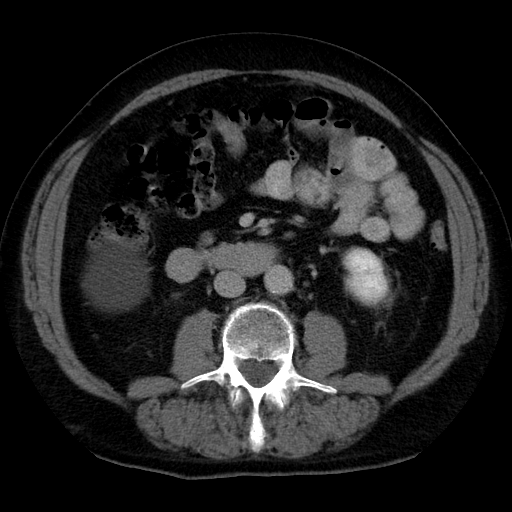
Picture 1: Contrast-enhanced CT (delayed phase), axial slice, soft-tissue window.
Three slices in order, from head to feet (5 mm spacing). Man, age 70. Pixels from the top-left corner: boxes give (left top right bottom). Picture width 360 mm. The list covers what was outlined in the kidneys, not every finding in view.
Left kidney: 5.0 × 3.4 cm; box (341 246 393 307).
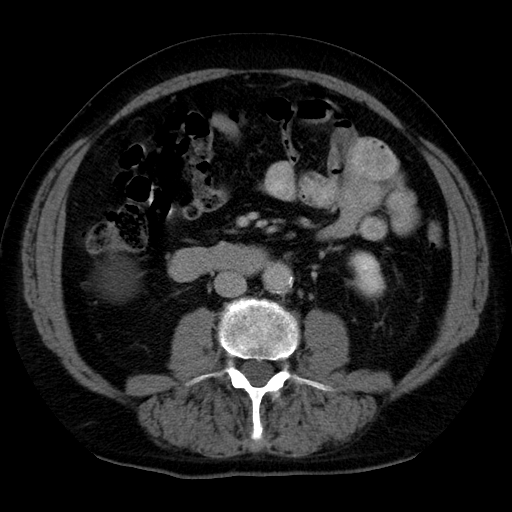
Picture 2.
The picture shows the left kidney, 3.8 × 2.4 cm; box (348 250 385 300).
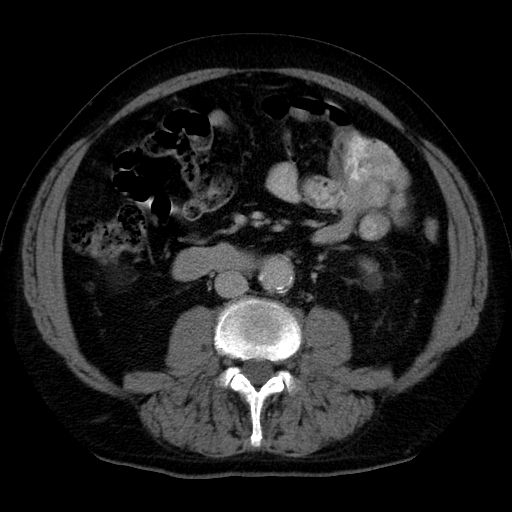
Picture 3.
The picture shows the left kidney, 2.2 × 1.0 cm; box (359 258 378 285).